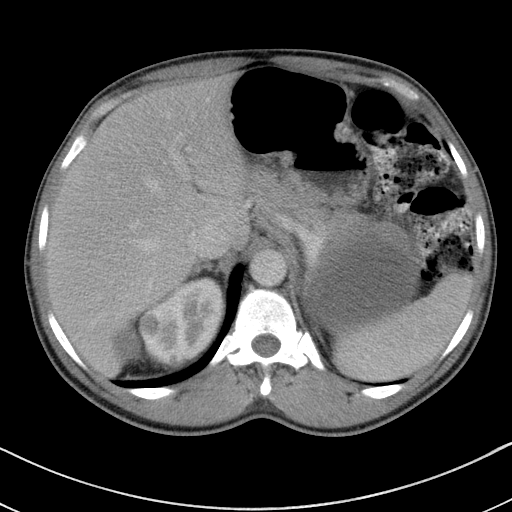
Picture 1: Axial slice of a contrast-enhanced CT (venous phase), soft-tissue window (W 350, L 50).
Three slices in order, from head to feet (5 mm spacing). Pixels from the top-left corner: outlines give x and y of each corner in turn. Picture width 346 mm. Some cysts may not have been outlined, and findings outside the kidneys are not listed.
The picture shows the right kidney, 69 × 46 mm, averaging 105 HU; <outline>209 277 220 285 224 304 221 321 210 343 192 360 172 369 150 360 139 332 140 317 183 283</outline>. The picture shows a mass in the left kidney (part 1 of 2), 9 × 8 mm; <outline>285 203 295 206 294 212 290 214 285 213 282 209</outline>. Mass in the left kidney (part 2 of 2): 93 × 87 mm, about 30 HU; <outline>356 211 372 214 380 219 391 219 412 232 422 246 424 261 418 272 417 294 412 301 400 309 344 331 327 330 306 313 301 302 301 284 306 267 306 256 314 250 320 240 317 235 302 229 300 223 319 222 326 230 331 231 344 223 347 214</outline>. The left kidney is seen (17 × 11 mm, about 115 HU); <outline>304 231 317 235 319 240 314 250 311 250 306 255 304 252 304 245 301 238 301 233</outline>.
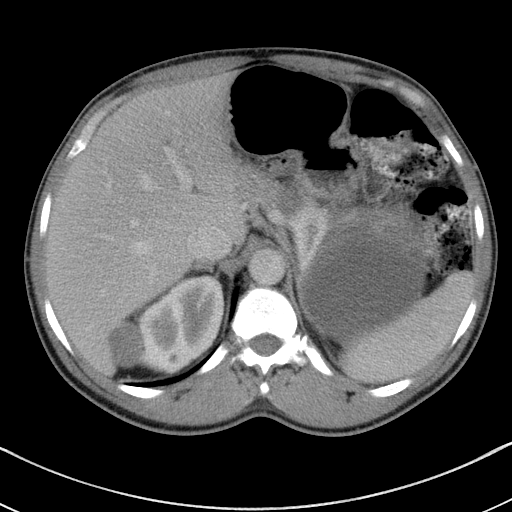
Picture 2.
The picture shows the right kidney, 78 mm in long axis, mean 100 HU; <outline>209 275 219 280 222 288 224 312 218 334 208 350 178 372 171 374 156 372 139 364 145 348 144 338 136 321 144 307 188 277</outline>. The left kidney is seen (28 × 18 mm, about 95 HU); <outline>297 226 303 226 306 230 311 230 313 227 317 227 320 230 320 232 319 235 317 237 314 245 309 255 307 256 303 263 298 263 291 230 295 229</outline>. A mass in the left kidney is seen (122 mm in long axis, averaging 30 HU); <outline>292 179 300 180 303 184 306 194 317 204 330 208 338 207 344 209 361 204 371 205 376 203 387 205 394 202 398 195 402 194 402 200 416 215 424 228 430 231 434 257 430 269 425 274 422 295 410 309 391 323 378 327 349 344 342 345 317 333 306 320 298 301 296 277 300 272 300 264 304 263 309 255 321 230 317 226 313 227 311 230 306 229 302 225 297 225 291 229 272 211 272 204 281 183</outline>.
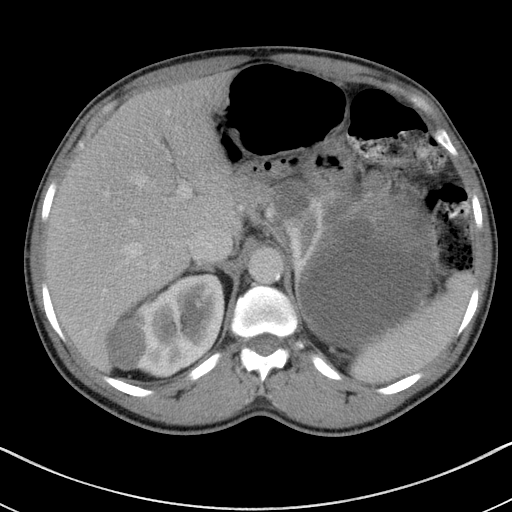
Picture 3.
The picture shows the right kidney, 84 mm in long axis; <outline>211 274 218 277 222 285 224 309 219 333 210 350 190 366 170 376 154 376 135 369 148 346 136 308 183 276</outline>. Left kidney: averaging 90 HU; <outline>315 227 316 230 309 251 295 272 285 230 306 231</outline>. A mass in the left kidney is seen (129 × 125 mm, averaging 30 HU); <outline>375 170 385 173 392 182 398 178 405 178 425 189 421 203 435 226 438 260 443 271 441 275 435 276 431 294 413 315 380 339 365 345 356 353 318 339 308 329 295 293 295 274 310 251 317 229 314 226 306 231 285 229 270 218 274 186 293 176 304 180 316 194 333 196 342 202 352 200 355 193 361 189 361 183 367 172</outline>.
Pathology of the mass in the left kidney: papillary RCC.